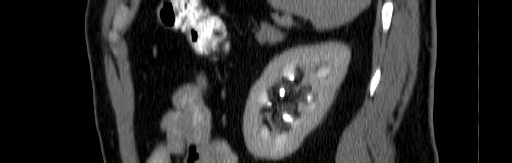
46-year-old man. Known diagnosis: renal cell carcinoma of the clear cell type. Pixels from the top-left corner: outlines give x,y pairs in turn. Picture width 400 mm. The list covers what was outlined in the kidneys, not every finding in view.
The picture shows the left kidney, 114 mm in long axis; outline (344,42,350,51,347,72,321,123,288,156,280,159,259,159,252,155,245,143,243,116,250,90,267,63,280,52,299,45).
Sagittal reformat of a contrast-enhanced CT (delayed phase), soft-tissue window (W 450, L 110).